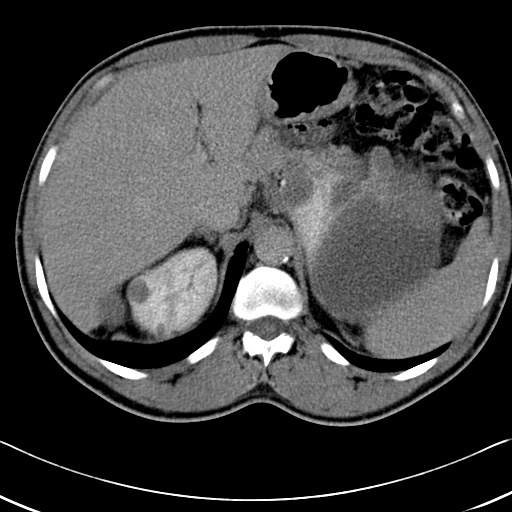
Contrast-enhanced CT (delayed phase), axial slice, soft-tissue window.
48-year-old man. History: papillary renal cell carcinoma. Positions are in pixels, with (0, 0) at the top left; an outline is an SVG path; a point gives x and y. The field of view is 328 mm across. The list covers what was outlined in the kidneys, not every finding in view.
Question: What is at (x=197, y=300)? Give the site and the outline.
Answer: Right kidney, 6.6 × 4.8 cm; outline M204 248L214 257L219 272L218 293L190 329L158 340L139 328L131 315L128 300L142 304L151 293L146 282L136 277L181 250Z.
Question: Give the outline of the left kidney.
Answer: Outline M329 179L331 182V193L336 200L333 210L313 244L304 246L297 231L294 215L313 203Z.
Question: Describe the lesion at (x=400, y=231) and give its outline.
Answer: Tumor in the left kidney, 11.9 × 11.2 cm; outline M375 147H384L393 158L398 157L409 160L416 168L426 166L432 182L440 194L443 224L439 239V260L430 275L418 282L417 286L406 291L398 299L386 304L363 324L351 323L331 315L318 300L312 289L305 247L313 244L334 210L336 200L332 193L331 180H327L313 203L294 214L281 210L273 204L270 197V187L279 177L282 167L295 160L303 161L318 177L329 178L341 174L358 181L364 177L366 158Z.